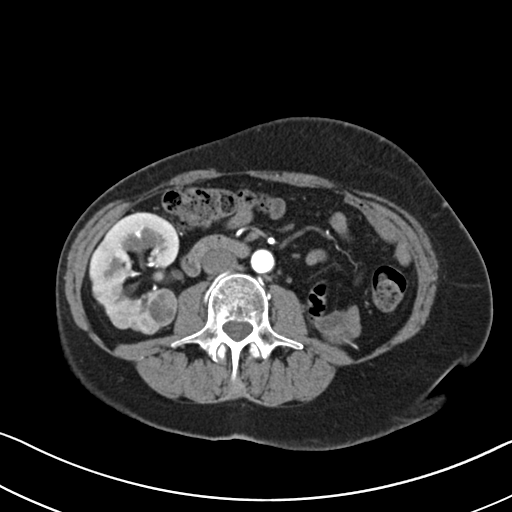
Picture 1: Axial slice of a contrast-enhanced CT (arterial phase), soft-tissue window (W 400, L 40).
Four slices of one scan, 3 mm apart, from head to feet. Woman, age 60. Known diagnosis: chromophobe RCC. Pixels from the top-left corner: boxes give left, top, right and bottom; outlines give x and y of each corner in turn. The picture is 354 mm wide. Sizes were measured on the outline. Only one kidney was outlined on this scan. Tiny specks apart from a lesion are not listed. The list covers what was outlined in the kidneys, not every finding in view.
FINDINGS:
1. Right kidney (part 1 of 2): 5 × 3 mm; <box>130 285 135 290</box>.
2. The picture shows the right kidney (part 2 of 2), <outline>139 211 155 214 173 224 179 243 176 258 165 270 166 278 156 283 159 289 145 302 145 311 154 322 167 324 150 334 116 327 93 296 89 276 90 258 106 231 121 218</outline>.
3. Outer part of the mass in the right kidney: 26 × 22 mm; <outline>160 288 167 288 173 292 176 297 177 304 174 319 164 324 159 324 154 322 146 310 147 299</outline>.
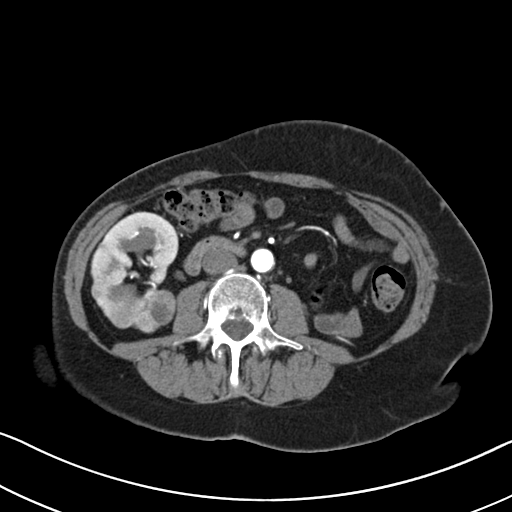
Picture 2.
FINDINGS:
1. The picture shows a mass in the right kidney (part 1 of 2), 23 × 12 mm; <outline>131 295 136 296 139 300 139 304 138 307 133 309 128 322 121 324 116 324 113 316 113 312 116 309 117 306 120 305 121 302 125 296</outline>.
2. A mass in the right kidney (part 2 of 2) is seen (24 mm in long axis, about 55 HU); <outline>160 290 171 292 175 299 175 309 173 317 170 321 162 324 155 323 151 319 146 308 147 298 151 293</outline>.
3. The right kidney is seen; <outline>137 211 148 211 164 217 174 227 178 239 177 254 167 268 164 280 158 285 158 290 146 298 145 309 151 319 159 325 150 332 144 332 132 325 126 328 117 327 96 304 91 293 91 261 96 247 114 223</outline>.
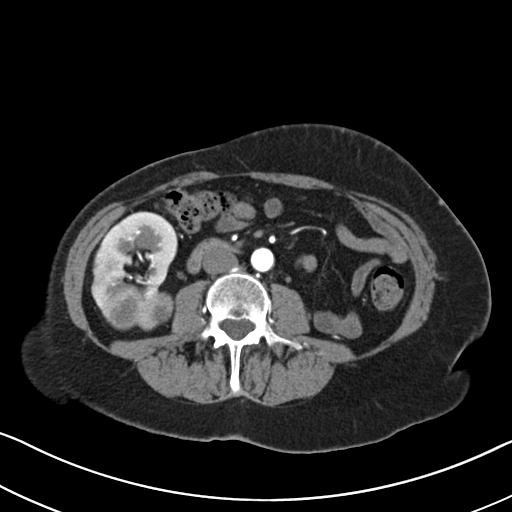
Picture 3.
FINDINGS:
1. The right kidney (part 1 of 2) is seen; <outline>138 211 150 211 163 216 176 233 177 247 158 292 145 299 139 292 127 287 107 302 104 316 94 301 91 286 94 256 105 234 120 220</outline>.
2. The picture shows the right kidney (part 2 of 2), <outline>145 313 157 323 154 328 148 330 143 329 137 325 142 315</outline>.
3. A mass in the right kidney is seen (49 × 27 mm, mean 60 HU); <outline>128 288 139 292 144 300 161 292 169 294 173 300 173 310 166 320 156 322 145 312 137 324 127 329 114 327 106 319 104 309 110 299</outline>.
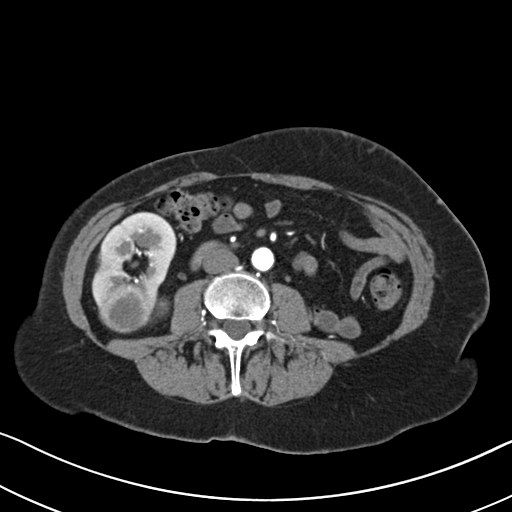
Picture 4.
FINDINGS:
1. Right kidney (part 1 of 2): 77 × 52 mm; <outline>140 211 148 211 164 218 175 233 176 247 165 279 157 288 157 299 153 301 145 296 138 287 124 284 107 294 98 307 94 301 91 286 98 267 101 243 107 231 125 217</outline>.
2. The picture shows the right kidney (part 2 of 2), <box>144 318 151 325</box>.
3. Mass in the right kidney: 49 × 33 mm, mean 55 HU; <outline>123 285 138 287 145 296 153 301 163 298 168 304 163 315 153 315 141 327 128 332 119 332 107 327 99 314 99 308 105 296</outline>.